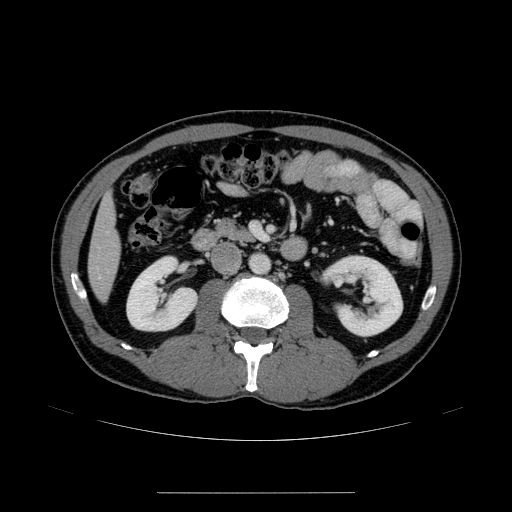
Picture 1: Axial slice of a contrast-enhanced CT, soft-tissue window (W 400, L 90).
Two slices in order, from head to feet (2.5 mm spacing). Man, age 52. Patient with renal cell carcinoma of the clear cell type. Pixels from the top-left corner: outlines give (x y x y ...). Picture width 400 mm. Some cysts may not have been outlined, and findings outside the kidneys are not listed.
Right kidney: 6.5 × 5.2 cm; outline (167 255 176 257 184 277 171 285 169 290 181 285 193 288 197 295 194 308 182 323 168 330 145 331 133 328 126 313 126 303 133 280 157 259). The picture shows the left kidney, 7.0 × 5.8 cm; outline (351 254 371 257 385 265 394 276 403 301 402 312 396 323 372 336 362 337 350 333 332 307 334 302 345 302 365 310 359 302 363 296 360 281 357 281 356 288 350 295 332 284 325 285 322 281 322 273 328 265).
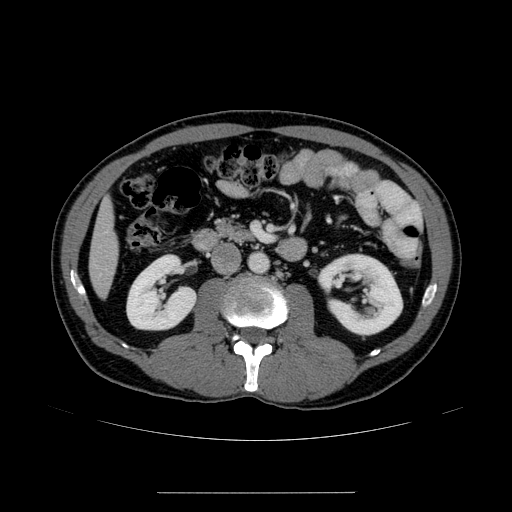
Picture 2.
Right kidney: 6.6 × 5.1 cm, averaging 190 HU; outline (165 254 177 255 183 274 167 276 168 281 176 279 165 293 168 297 180 285 192 287 196 294 192 309 180 323 168 329 146 330 134 327 126 312 127 297 133 279 158 257). The left kidney is seen (7.2 × 6.0 cm); outline (342 255 370 255 386 265 394 276 403 307 396 321 370 335 353 333 327 309 318 276 325 265).